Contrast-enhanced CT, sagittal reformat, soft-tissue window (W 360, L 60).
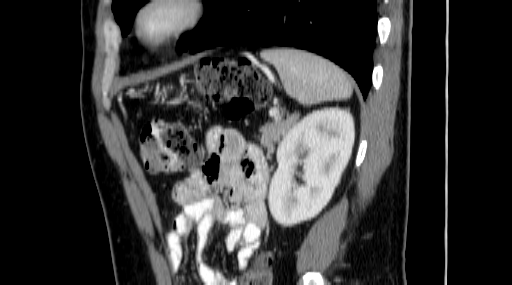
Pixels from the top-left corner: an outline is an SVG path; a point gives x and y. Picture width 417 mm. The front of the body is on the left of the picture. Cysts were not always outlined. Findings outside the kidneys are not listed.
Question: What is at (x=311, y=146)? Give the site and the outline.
Answer: Left kidney, 10.8 cm in long axis; outline M323 107H341L352 116L354 142L350 158L331 198L316 216L292 226H283L272 217L268 200L270 184L278 167L277 147L289 129L307 114Z.